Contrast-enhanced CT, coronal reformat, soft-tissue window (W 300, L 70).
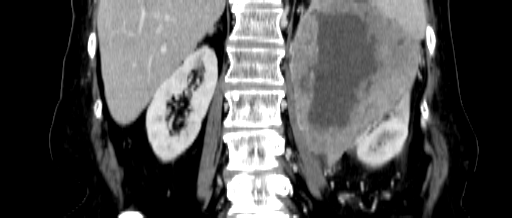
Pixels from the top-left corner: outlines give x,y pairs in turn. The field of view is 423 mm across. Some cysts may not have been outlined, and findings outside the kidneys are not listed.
FINDINGS:
1. The picture shows the right kidney, outline (207,45,217,58,217,77,200,129,189,147,171,162,163,162,154,153,147,135,145,119,148,106,157,88,181,65,185,58,200,46).
2. Region outlined for the mass in the left kidney: outline (319,3,361,3,377,9,381,14,393,21,407,41,415,48,414,57,417,67,408,99,403,100,376,123,360,134,352,147,341,154,339,159,319,159,303,147,299,141,300,133,294,110,294,86,291,81,291,56,289,48,301,16,309,6,316,6).
3. The picture shows the left kidney, outline (403,100,407,100,408,134,400,153,377,169,364,165,350,150,358,137).
IMPRESSION: Tissue diagnosis of the mass in the left kidney: clear cell renal cell carcinoma.